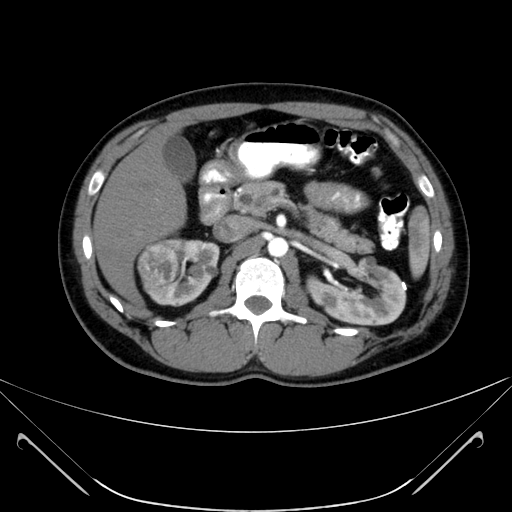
Axial slice of a contrast-enhanced CT (arterial phase), soft-tissue window (W 350, L 50), mean of 3 thin slices.
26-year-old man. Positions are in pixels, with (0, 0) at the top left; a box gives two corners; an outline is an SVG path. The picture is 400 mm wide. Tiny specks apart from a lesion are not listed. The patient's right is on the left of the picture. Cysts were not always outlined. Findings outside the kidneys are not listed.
[{"finding": "tumor in the upper pole of the right kidney", "details": "36 × 33 mm, about 75 HU", "outline": "M160 242L174 249L178 258V269L175 278L170 282L158 286H148L143 284L139 275L137 259L139 253L147 246Z"}, {"finding": "cyst in the upper pole of the right kidney (no. 1)", "details": "6 mm in long axis", "box": "x1=173 y1=232 x2=178 y2=237"}, {"finding": "right kidney", "outline": "M179 238L217 244L219 249L217 268L206 266L205 272L212 277L196 299L176 306L159 304L145 292L143 284L149 287L166 285L175 278L179 270L176 252L160 241Z"}, {"finding": "cyst in the upper pole of the right kidney (no. 2)", "details": "11 × 8 mm, averaging 15 HU", "outline": "M206 266L216 267L218 271L217 274L213 276L209 275L205 271Z"}, {"finding": "left kidney", "details": "79 × 52 mm", "outline": "M364 258L368 266L375 263L396 273L405 285V301L396 320L390 323H349L329 315L323 306L312 299L307 290V279L312 276L325 283L332 277L349 288H360L364 295L372 299L377 295V289L352 275L359 260Z"}]
Pathology of the tumor in the upper pole of the right kidney: renal cell carcinoma of the clear cell type.